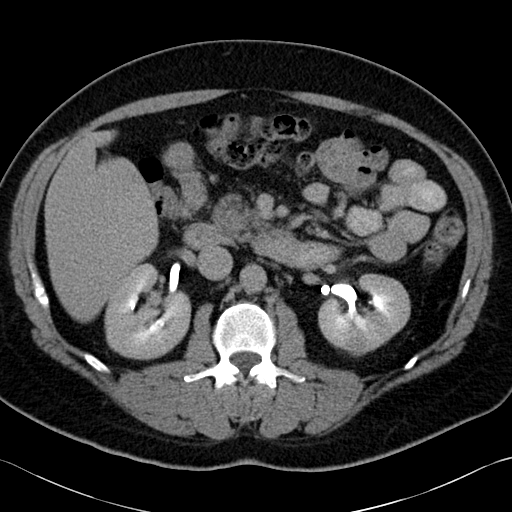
Picture 1: Axial slice of a delayed-phase CT, soft-tissue window (W 350, L 50).
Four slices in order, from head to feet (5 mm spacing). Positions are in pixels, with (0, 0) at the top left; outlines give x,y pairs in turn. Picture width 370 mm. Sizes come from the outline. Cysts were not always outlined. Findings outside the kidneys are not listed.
FINDINGS:
1. Right kidney: 70 × 62 mm; outline (146,263,155,266,165,278,162,296,167,294,170,279,177,283,178,289,188,295,191,308,190,320,182,339,168,352,154,358,137,359,122,356,109,347,105,331,105,313,109,298,121,278,136,266).
2. The picture shows a tumor in the middle part of the left kidney, 19 × 16 mm; outline (355,331,360,331,364,333,366,338,367,349,364,354,355,356,350,354,346,350,345,346,346,339,351,333).
3. The left kidney is seen (69 × 52 mm); outline (371,273,400,281,408,295,410,312,405,326,385,344,366,352,367,338,362,331,355,330,346,339,344,350,334,347,324,336,319,326,318,312,333,288,345,283,352,283,358,298,357,304,359,302,365,307,369,296,354,283,361,275).
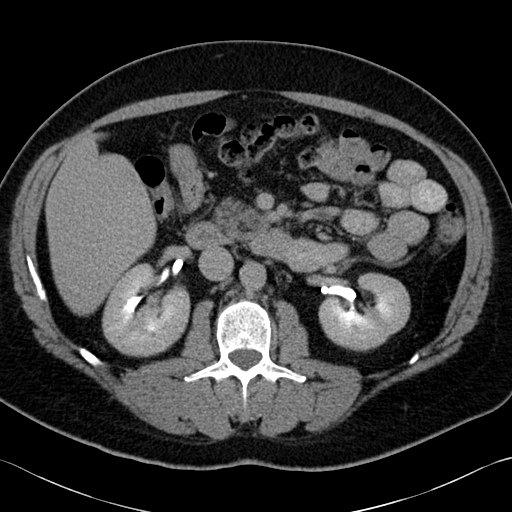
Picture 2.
FINDINGS:
1. Right kidney: 70 × 60 mm; outline (144,263,155,268,159,265,157,273,164,270,168,273,168,277,162,285,152,288,150,292,161,290,164,293,176,282,185,285,190,302,186,327,181,337,162,352,148,356,121,353,109,344,103,332,102,319,106,301,116,281,130,268).
2. The picture shows the left kidney, 68 mm in long axis; outline (378,273,403,283,410,302,409,316,404,327,382,344,364,351,335,344,326,336,318,313,326,295,334,288,349,283,356,293,355,306,360,312,358,303,364,304,372,300,373,297,368,294,363,295,358,289,359,275).
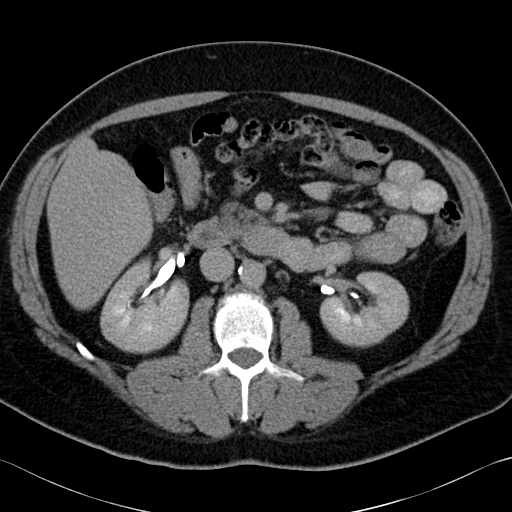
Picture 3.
FINDINGS:
1. The picture shows the right kidney, 72 × 61 mm; outline (148,256,153,264,160,260,173,269,173,276,185,279,189,291,189,305,183,326,166,346,147,353,135,353,118,348,105,338,100,318,114,282,140,258).
2. The picture shows the left kidney, 66 × 53 mm; outline (376,271,399,280,408,297,407,317,399,328,378,343,364,347,347,345,333,338,324,327,320,316,322,302,347,280,355,280,357,274,362,272).
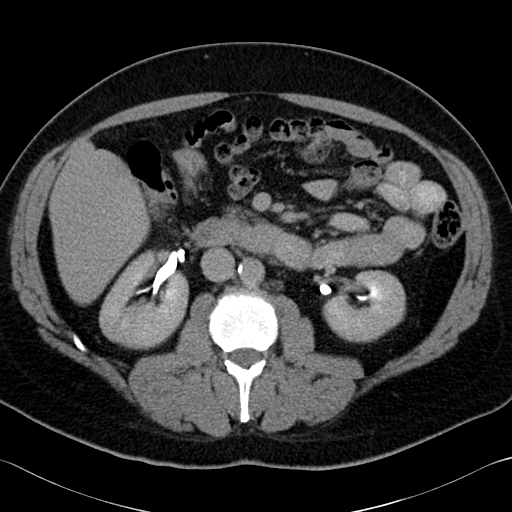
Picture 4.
FINDINGS:
1. Right kidney: 74 × 58 mm; outline (147,250,153,250,186,278,188,300,180,326,157,346,147,349,121,346,110,340,102,331,99,321,102,304,116,278,132,260).
2. The left kidney is seen (62 mm in long axis); outline (362,271,387,272,398,279,403,287,406,299,403,319,379,338,364,343,338,336,330,328,322,313,326,299,337,293,342,282,353,279).
IMPRESSION: Pathology of the tumor in the middle part of the left kidney: papillary renal cell carcinoma.